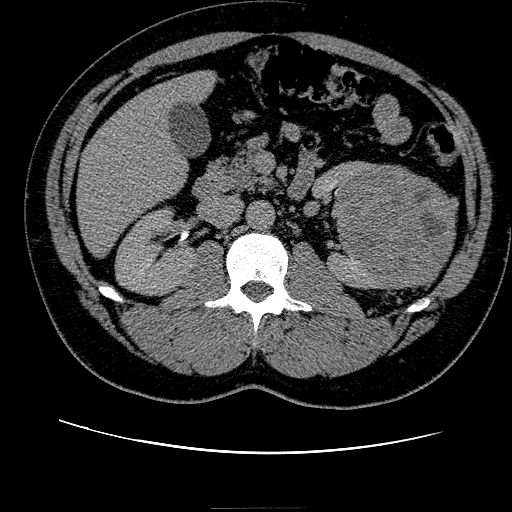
Picture 1: Contrast-enhanced CT (delayed phase), axial slice, soft-tissue window (W 300, L 70), mean of 5 thin slices.
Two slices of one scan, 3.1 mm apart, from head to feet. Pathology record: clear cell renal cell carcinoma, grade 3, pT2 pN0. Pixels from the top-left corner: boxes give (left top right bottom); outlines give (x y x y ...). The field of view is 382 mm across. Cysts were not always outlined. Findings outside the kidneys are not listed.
The picture shows the right kidney, 69 × 56 mm; outline (168 207 173 212 173 219 182 223 191 245 195 250 194 265 180 285 164 295 149 296 130 291 116 279 115 262 118 248 138 220 151 212). The left kidney (part 1 of 3) is seen; box (324 221 329 230). The left kidney (part 2 of 3) is seen; outline (361 162 352 174 341 180 335 190 334 202 332 200 327 208 331 211 333 204 334 219 329 215 321 217 326 208 323 204 318 213 315 213 315 199 312 189 316 179 342 163). Left kidney (part 3 of 3): outline (331 239 339 243 340 252 351 259 357 270 374 287 360 289 347 285 329 271 326 262 332 249 327 246 327 240). A tumor in the left kidney is seen (105 × 91 mm); outline (362 162 405 167 416 175 429 178 448 197 456 198 453 245 444 265 429 285 391 290 375 287 342 249 333 213 336 191 341 180 352 174).
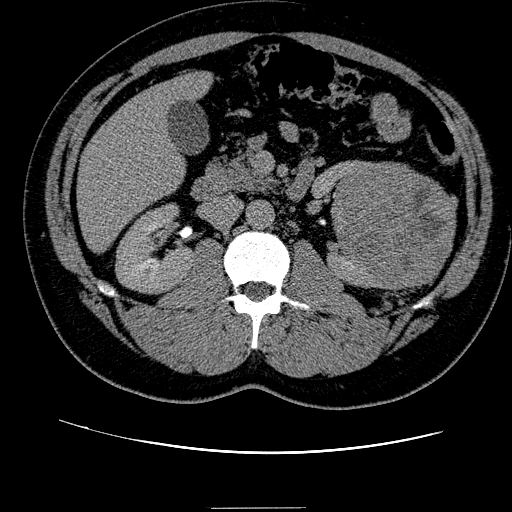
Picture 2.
The right kidney is seen (73 mm in long axis); outline (167 203 175 203 179 209 176 219 179 226 167 242 153 253 158 258 162 258 166 248 174 247 173 241 179 236 178 231 183 227 187 240 185 243 193 253 190 268 179 283 167 291 148 294 130 289 119 281 115 270 116 252 120 241 135 220 146 211). Left kidney (part 1 of 3): 6 × 5 mm; box (319 217 326 224). The picture shows the left kidney (part 2 of 3), outline (360 161 338 180 332 191 333 199 323 204 322 209 315 213 312 205 314 198 311 190 317 175 340 162). Left kidney (part 3 of 3): outline (328 241 336 242 339 252 352 264 356 274 368 286 354 285 336 276 327 263 327 244). The picture shows a tumor in the left kidney, 105 mm in long axis; outline (361 161 392 161 407 164 416 171 431 177 447 194 456 197 455 227 451 249 430 283 395 291 369 286 339 251 332 224 331 207 338 181).